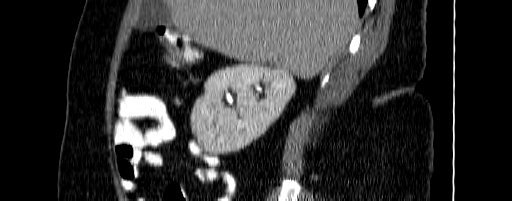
Contrast-enhanced CT (delayed phase), sagittal reformat, soft-tissue window.
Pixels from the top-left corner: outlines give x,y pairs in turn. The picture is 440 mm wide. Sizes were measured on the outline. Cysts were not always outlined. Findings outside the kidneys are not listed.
- Right kidney: 9.9 × 6.8 cm; outline (232,64,256,64,287,70,292,76,295,88,275,121,240,150,213,153,204,150,193,133,191,115,211,73)